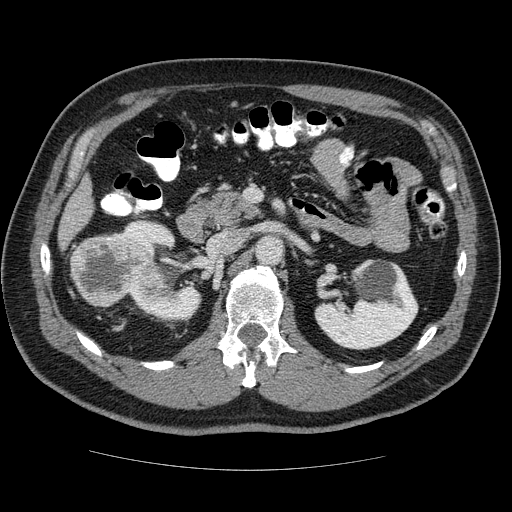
Picture 1: Contrast-enhanced CT (venous phase), axial slice, soft-tissue window (W 400, L 50).
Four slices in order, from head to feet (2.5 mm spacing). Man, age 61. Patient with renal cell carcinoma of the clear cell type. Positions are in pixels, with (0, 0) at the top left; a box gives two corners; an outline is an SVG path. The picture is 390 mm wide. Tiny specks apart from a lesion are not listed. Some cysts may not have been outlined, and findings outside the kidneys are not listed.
Tumor in the right kidney: 77 × 60 mm; outline M122 231L150 241L166 285L159 297L147 302L126 294L104 307L90 304L80 294L70 275V254L79 242L88 237Z. The picture shows the right kidney, outline M138 220L155 222L165 225L173 235V246L165 249L179 269L173 287L176 290L180 284H184L185 281L192 282L201 298L199 307L189 319H163L147 313L135 302L134 298L147 302L159 297L166 285L162 271L156 262H160L158 253L155 257L153 244L147 238L123 232L127 224Z. The left kidney (part 1 of 2) is seen; outline M366 260H374L362 270L354 285L352 279L353 270Z. The left kidney (part 2 of 2) is seen; outline M390 262L397 264L402 270L417 305L415 317L408 328L393 339L365 349L344 347L331 340L315 318L316 306L323 302H335L337 298L333 294L338 292L349 309L359 295L368 301L383 299L391 293L397 281L396 271Z. Left renal cyst: 34 mm in long axis; outline M375 260H384L392 264L396 275V282L391 292L383 298L374 300L362 297L357 292L355 285L362 270Z.
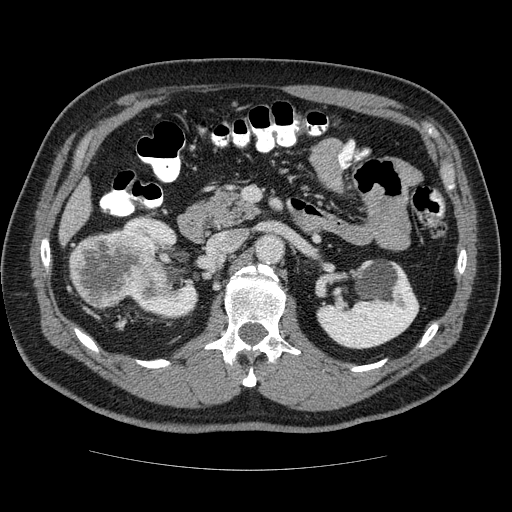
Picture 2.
Tumor in the right kidney: 80 × 64 mm; outline M122 229L143 235L155 245V255L165 271L168 288L164 296L150 305H144L127 296L113 306L97 308L81 298L70 279L69 258L71 251L83 239L99 233Z. Right kidney: outline M144 217L157 220L173 230L175 241L172 251L175 254L171 257L170 265L180 269L179 276L192 280L197 293L195 306L188 314L165 317L143 309L136 303L145 306L154 304L164 296L169 284L166 271L156 255L154 242L143 234L122 228L129 221Z. The left kidney (part 1 of 2) is seen; outline M372 260L369 265L361 270L359 276L355 279L354 276L356 269L364 261Z. The picture shows the left kidney (part 2 of 2), outline M390 261L397 263L406 275L418 304L411 324L397 336L367 348L346 347L330 338L317 319L318 307L324 303H334V295L339 292L350 308L360 299V296L367 300L385 297L391 292L398 280L396 271Z. The picture shows a left renal cyst, 34 × 28 mm; outline M375 260L388 261L395 268L397 276L396 283L391 292L383 297L370 299L360 296L355 285L361 270Z.
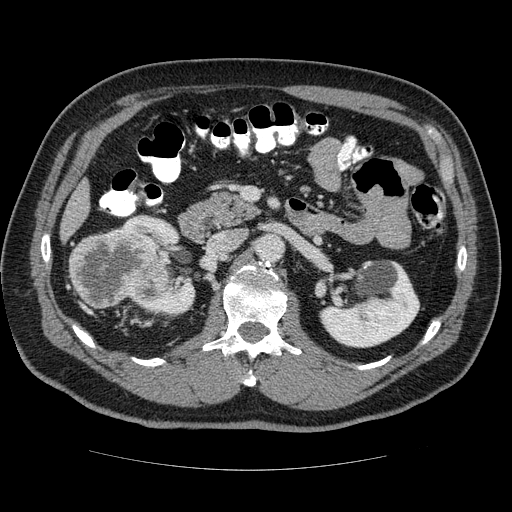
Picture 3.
The picture shows a tumor in the right kidney, 81 × 66 mm; outline M122 226L150 237L157 245V254L164 262L170 284L168 293L160 301L158 310L154 312L147 311L129 297L115 305L95 308L84 302L74 289L69 277V258L76 244L89 235Z. Right kidney: outline M142 215L162 220L175 228L178 236L176 244L179 249V258L170 257L168 266L173 270L174 277L181 274L179 269L184 270L191 279L195 291L192 306L185 312L176 315L154 313L170 291L169 272L158 254V245L146 234L123 226L129 219Z. The left kidney (part 1 of 2) is seen; outline M372 261L360 270L359 277L356 279L357 271L363 262Z. The left kidney (part 2 of 2) is seen; outline M390 261L400 265L418 302V310L410 325L390 339L369 347H351L333 339L323 326L319 311L333 304L335 295L339 293L349 307L365 300L367 296L383 297L398 280L396 270Z. A left renal cyst is seen (34 × 26 mm); outline M386 260L390 261L397 274V280L393 287L386 293H378L374 296L359 294L356 288V282L360 277V270L373 261Z.
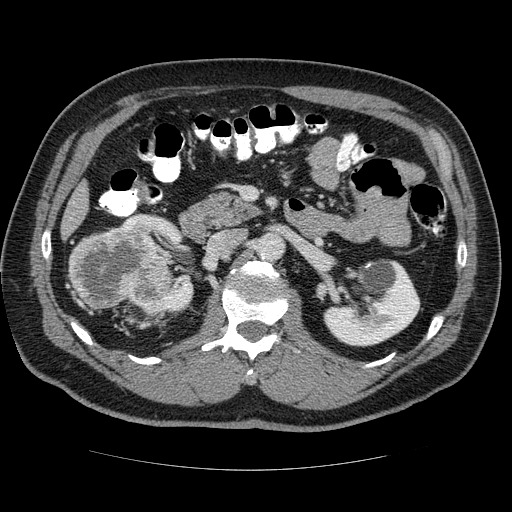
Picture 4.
A tumor in the right kidney (part 1 of 2) is seen (86 × 72 mm); outline M122 224L147 232L164 254L172 278L163 316L146 318L139 307L125 300L110 307L95 309L89 307L72 288L68 277L70 254L82 238Z. Tumor in the right kidney (part 2 of 2): 8 × 6 mm; box x1=126 y1=314 x2=134 y2=323. Right kidney (part 1 of 2): outline M135 215L158 216L175 225L182 237L181 257L185 262L176 260L168 266L164 253L147 232L123 222Z. Right kidney (part 2 of 2): 38 mm in long axis; outline M177 265L188 271L193 288L192 297L185 308L178 311L165 312V302L172 291V274L176 277L182 273L174 270Z. Left kidney (part 1 of 3): 8 mm in long axis; box x1=357 y1=272 x2=359 y2=282. Left kidney (part 2 of 3): box x1=363 y1=262 x2=373 y2=268. The left kidney (part 3 of 3) is seen; outline M386 260L395 261L401 265L415 288L419 301L418 310L412 322L390 338L371 345H350L333 336L324 321V313L327 308L336 305V296L339 295L341 305H357L361 313L366 311V304L371 298L392 287L395 281L396 272L391 263Z. Left renal cyst: 30 × 24 mm; outline M380 260L388 261L391 263L395 273V281L392 287L387 288L381 293H373L361 289L362 285L359 280L360 271L361 269Z.